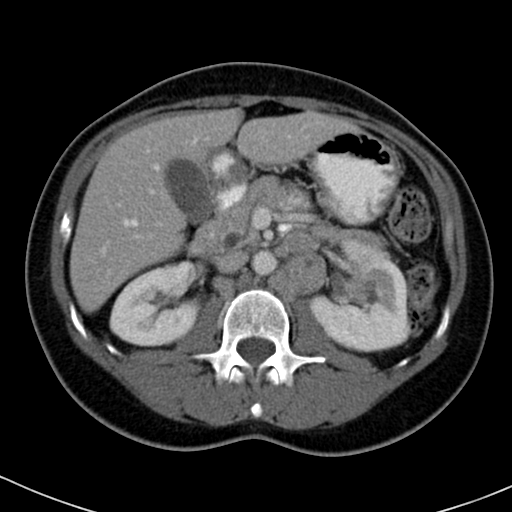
Axial slice of a venous-phase CT, soft-tissue window (W 450, L 110).
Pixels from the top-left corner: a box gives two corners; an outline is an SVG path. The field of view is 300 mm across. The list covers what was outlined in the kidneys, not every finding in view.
- Right kidney: 62 × 45 mm; outline M183 261L190 262L195 283L184 296L197 297L199 310L195 323L188 333L167 344L140 346L124 341L112 332L110 327L112 306L125 285L143 272L156 267Z
- Left kidney: 69 × 58 mm; outline M348 240H356L388 252L405 278L410 332L406 342L398 346L369 352L340 346L325 334L313 315L311 299L320 294L329 295L330 281L344 259L342 244Z
- Outer part of the left renal mass: 6 × 5 mm; box x1=367 y1=287 x2=374 y2=296